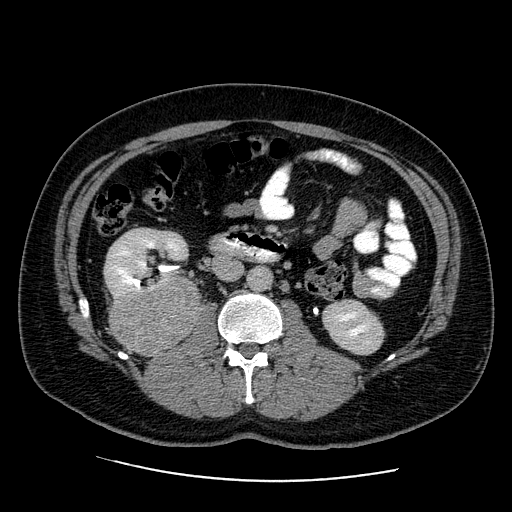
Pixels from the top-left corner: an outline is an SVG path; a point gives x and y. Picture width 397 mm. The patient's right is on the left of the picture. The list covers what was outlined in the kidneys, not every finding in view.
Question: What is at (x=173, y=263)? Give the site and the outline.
Answer: Right kidney, 7.4 cm in long axis; outline M135 227L174 231L183 236L188 245L189 256L182 267L191 271V280L181 275L166 276L152 284L126 289L112 299L104 284L105 255L115 239Z.
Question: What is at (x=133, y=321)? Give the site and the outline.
Answer: Region outlined for the mass in the right kidney; outline M171 276H181L194 281L201 296L197 319L190 335L156 355L144 356L124 349L110 334L108 310L115 296L124 290L152 285Z.
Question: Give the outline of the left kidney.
Answer: Outline M351 299L375 312L384 331L379 348L366 355L354 354L340 348L322 322V312L326 306Z, 5.2 cm in long axis, about 130 HU.
The mass in the right kidney proved to be renal cell carcinoma of the clear cell type.
Axial slice of a contrast-enhanced CT (delayed phase), soft-tissue window (W 360, L 60).